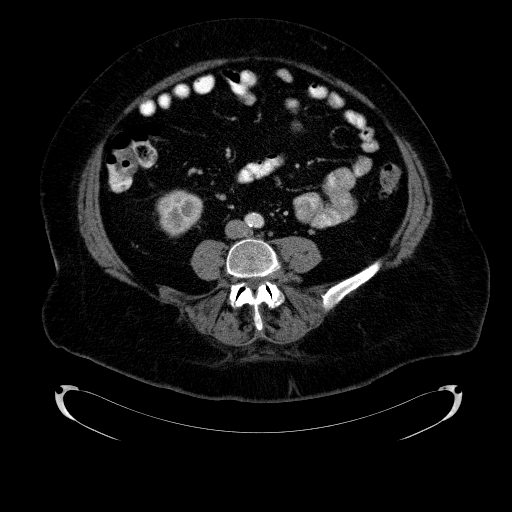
Picture 1: Contrast-enhanced CT, axial slice, soft-tissue window (W 400, L 90).
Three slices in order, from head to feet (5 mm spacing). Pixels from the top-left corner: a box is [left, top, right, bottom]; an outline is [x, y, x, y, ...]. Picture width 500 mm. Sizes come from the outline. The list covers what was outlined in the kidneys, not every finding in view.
- Right kidney: 49 mm in long axis, mean 115 HU; outline [180, 190, 200, 198, 203, 206, 200, 217, 190, 229, 177, 236, 169, 236, 161, 229, 155, 207, 160, 197, 171, 191]
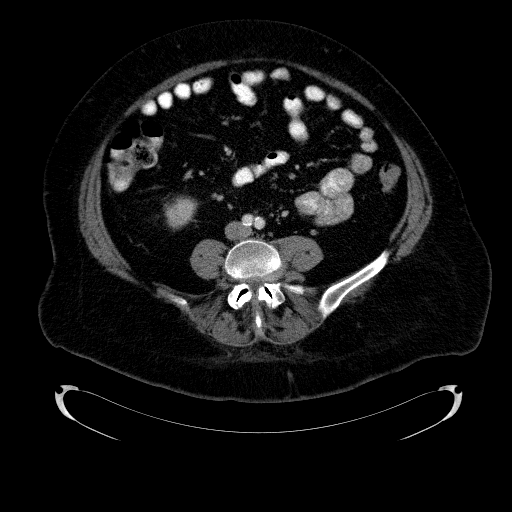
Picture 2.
- Right kidney: 38 × 32 mm; outline [179, 195, 194, 198, 197, 205, 192, 220, 179, 229, 172, 230, 165, 221, 163, 208, 164, 204]
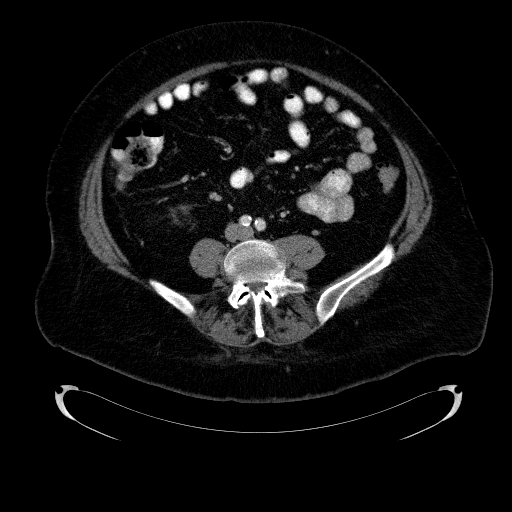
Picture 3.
- Right kidney: 9 × 8 mm; box [180, 206, 187, 213]